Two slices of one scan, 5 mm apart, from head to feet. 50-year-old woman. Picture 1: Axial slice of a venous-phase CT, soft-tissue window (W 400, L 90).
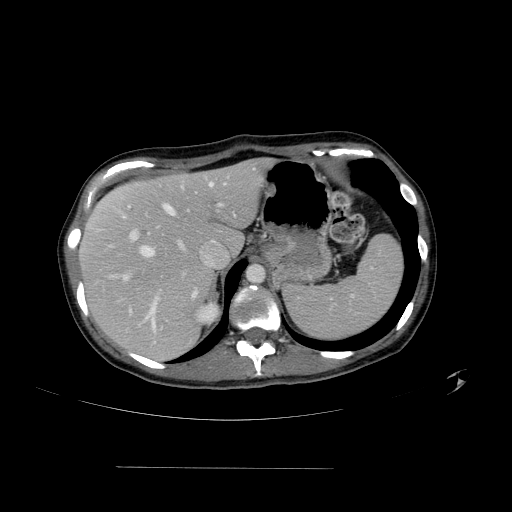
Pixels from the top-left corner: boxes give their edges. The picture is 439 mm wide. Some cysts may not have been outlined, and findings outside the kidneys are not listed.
FINDINGS: The right kidney is seen (24 mm in long axis, about 180 HU); box (left=194, top=302, right=220, bottom=324).
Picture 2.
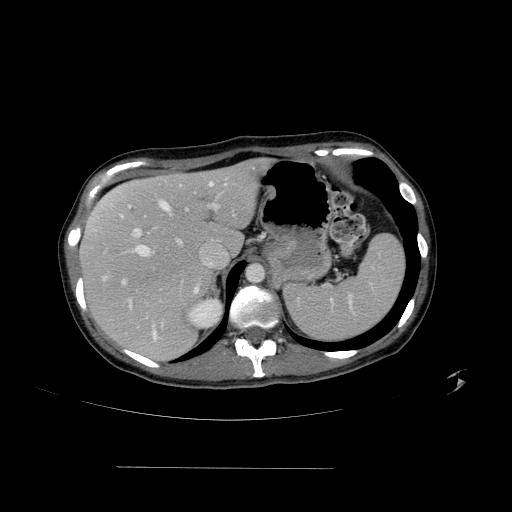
FINDINGS: Right kidney: 34 mm in long axis, about 190 HU; box (left=186, top=297, right=223, bottom=329).